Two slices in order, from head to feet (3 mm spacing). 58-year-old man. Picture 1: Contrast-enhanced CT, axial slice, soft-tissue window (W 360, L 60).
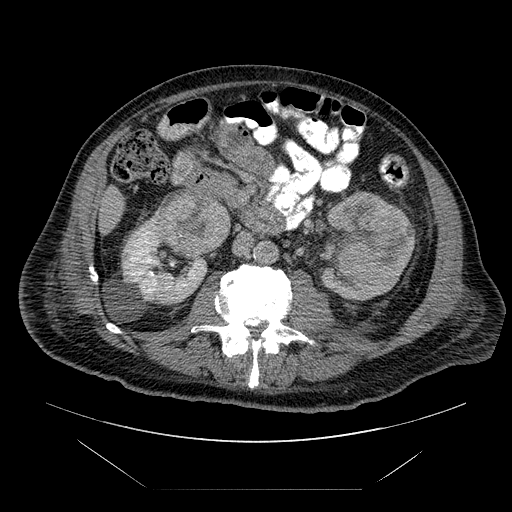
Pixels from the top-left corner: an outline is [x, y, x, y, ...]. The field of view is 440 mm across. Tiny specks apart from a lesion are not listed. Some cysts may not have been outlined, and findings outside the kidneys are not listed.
- Right renal cyst: 43 mm in long axis; outline [115, 278, 139, 284, 146, 304, 146, 309, 140, 318, 125, 322, 118, 322, 109, 318, 102, 295, 103, 285, 107, 280]
- Right kidney: outline [151, 216, 154, 216, 156, 235, 164, 244, 159, 249, 168, 251, 170, 249, 177, 255, 175, 258, 181, 261, 204, 256, 207, 264, 207, 272, 195, 291, 182, 302, 171, 305, 146, 302, 139, 284, 123, 279, 121, 273, 120, 254, 127, 237]
- Mass in the right kidney: 67 mm in long axis; outline [177, 189, 195, 190, 222, 203, 228, 211, 229, 233, 221, 246, 204, 255, 183, 257, 160, 242, 155, 230, 154, 215, 168, 193]
- Left kidney: outline [365, 191, 385, 201, 370, 215, 360, 216, 353, 229, 343, 237, 335, 256, 340, 277, 361, 293, 373, 297, 350, 300, 327, 289, 321, 280, 322, 272, 328, 265, 331, 239, 334, 234, 341, 234, 329, 225, 327, 214, 347, 196]
- Cyst in the left kidney: 83 × 62 mm; outline [386, 202, 403, 210, 414, 225, 414, 247, 408, 263, 392, 289, 369, 296, 340, 277, 336, 256, 343, 237, 353, 229, 360, 216, 370, 215, 381, 203]
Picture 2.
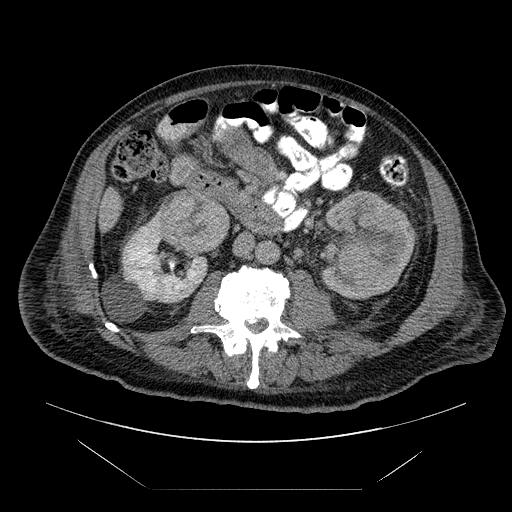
- Right renal cyst: 44 × 38 mm; outline [113, 276, 135, 282, 139, 286, 146, 301, 147, 307, 146, 310, 133, 321, 119, 322, 109, 318, 104, 307, 102, 298, 102, 287, 103, 283]
- Right kidney: outline [155, 215, 159, 235, 166, 243, 160, 243, 159, 250, 179, 251, 174, 254, 181, 259, 184, 257, 183, 254, 193, 257, 202, 254, 207, 260, 207, 272, 201, 284, 188, 297, 170, 304, 147, 301, 136, 282, 122, 276, 120, 257, 124, 245, 134, 230]
- Mass in the right kidney: 64 × 56 mm; outline [187, 189, 197, 191, 220, 203, 229, 217, 227, 235, 222, 243, 213, 250, 194, 256, 175, 250, 162, 239, 159, 230, 156, 214, 164, 196, 175, 191]
- Left kidney: outline [359, 190, 368, 191, 380, 196, 383, 201, 374, 210, 368, 222, 364, 222, 366, 216, 360, 216, 358, 228, 343, 237, 336, 254, 339, 275, 347, 283, 369, 297, 347, 298, 328, 289, 321, 276, 327, 264, 331, 237, 335, 232, 326, 222, 326, 213, 334, 203]
- Cyst in the left kidney: 84 × 62 mm; outline [384, 201, 406, 213, 414, 229, 414, 245, 397, 284, 388, 291, 367, 296, 340, 275, 337, 255, 343, 237, 358, 228, 360, 216, 366, 216, 363, 222, 368, 222, 374, 210]